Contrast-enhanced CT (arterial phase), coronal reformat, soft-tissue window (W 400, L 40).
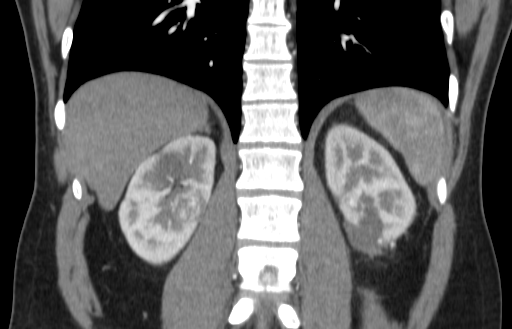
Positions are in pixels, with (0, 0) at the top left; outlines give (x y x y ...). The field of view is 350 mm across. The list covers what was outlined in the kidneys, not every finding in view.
The picture shows the right kidney, outline (190 135 209 137 215 147 213 184 209 201 205 206 204 200 198 190 194 188 179 189 173 194 171 210 175 217 183 222 197 221 198 223 176 255 161 264 152 264 137 255 129 246 118 220 118 211 129 181 138 164 173 139). The picture shows the left kidney, 92 × 50 mm; outline (333 124 350 124 380 143 392 156 414 197 413 218 393 243 382 246 378 242 383 226 376 216 366 215 357 224 344 220 326 176 325 143).